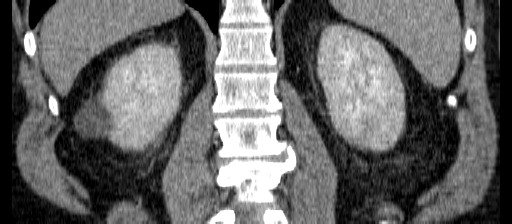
Coronal reformat of a delayed-phase CT, soft-tissue window (W 360, L 60).
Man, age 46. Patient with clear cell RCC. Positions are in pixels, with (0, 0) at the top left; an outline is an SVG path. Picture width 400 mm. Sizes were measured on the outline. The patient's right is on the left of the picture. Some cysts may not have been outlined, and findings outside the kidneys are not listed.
| Finding | Details | Position |
|---|---|---|
| Cyst in the middle part of the right kidney | 3.4 × 3.1 cm, averaging 10 HU | outline M93 96H96L107 106L113 119L112 129L101 137H85L76 130L75 126L74 119L75 115L83 107L85 102Z |
| Right kidney | 9.1 cm in long axis, mean 125 HU | outline M148 42H162L177 48L182 78L179 110L157 143L145 149H121L107 136L113 127L114 118L107 106L98 97L109 68L117 58Z |
| Left kidney | 10.9 × 6.3 cm, about 130 HU | outline M339 22L359 29L380 42L390 55L403 86L405 110L404 130L391 149H358L334 128L316 68L319 42L325 26Z |
| Outer part of the left renal mass | 1.1 cm in long axis | outline M363 119H372L374 125L371 130L363 129L364 126L361 122Z |